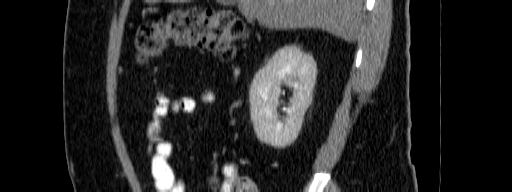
Contrast-enhanced CT, sagittal reformat, soft-tissue window (W 360, L 60).
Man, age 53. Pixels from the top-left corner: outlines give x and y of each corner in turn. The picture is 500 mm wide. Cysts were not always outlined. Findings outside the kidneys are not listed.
The picture shows the right kidney, 104 mm in long axis, mean 110 HU; <outline>295 44 312 54 316 63 316 83 311 104 296 139 286 147 273 147 260 142 254 132 250 119 249 87 255 72 274 51</outline>.